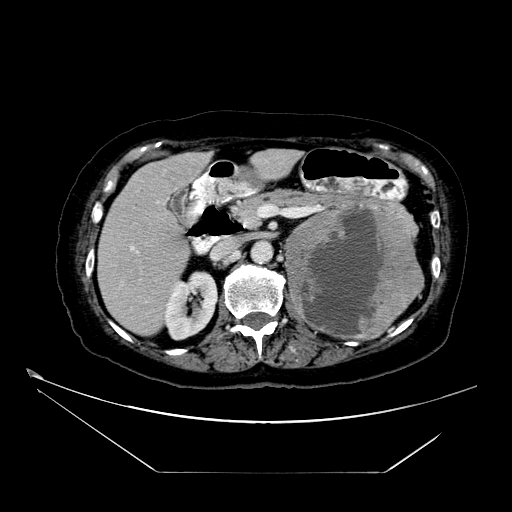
Axial slice of a contrast-enhanced CT, soft-tissue window.
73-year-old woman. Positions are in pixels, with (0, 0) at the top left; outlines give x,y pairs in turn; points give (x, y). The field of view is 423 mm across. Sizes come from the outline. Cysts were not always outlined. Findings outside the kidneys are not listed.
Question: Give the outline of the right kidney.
Answer: Outline (195,271,207,272,211,275,217,291,211,318,198,332,184,339,173,339,164,317,173,286,177,281,187,280), 63 × 39 mm.
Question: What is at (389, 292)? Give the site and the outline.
Answer: Region outlined for the tumor in the left kidney; outline (369,200,379,205,381,243,389,261,399,271,412,268,420,273,422,279,408,306,378,337,365,340,340,339,312,329,298,317,291,300,285,265,285,244,291,231,312,216,339,208,347,202).
Pathology of the tumor in the left kidney: clear cell RCC.